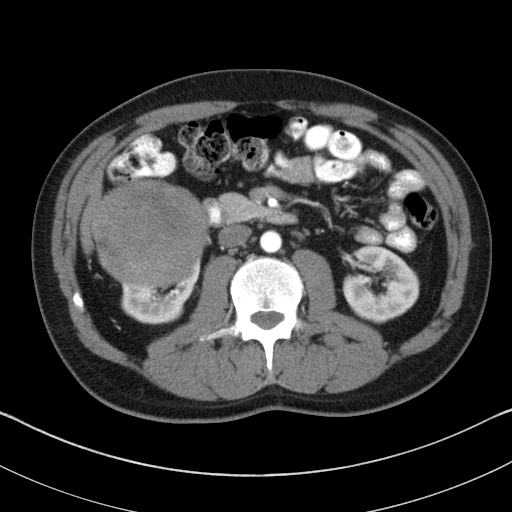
Picture 1: Arterial-phase CT, axial slice, soft-tissue window (W 400, L 50).
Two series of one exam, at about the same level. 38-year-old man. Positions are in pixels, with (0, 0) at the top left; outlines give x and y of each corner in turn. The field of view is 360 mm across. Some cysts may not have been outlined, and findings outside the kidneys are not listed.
[{"finding": "tumor in the right kidney", "details": "8.5 cm in long axis, mean 60 HU", "outline": "<outline>141 180 161 180 186 189 198 199 207 214 209 241 190 276 164 287 133 287 119 283 102 268 92 232 91 219 95 205 114 188</outline>"}, {"finding": "right kidney", "details": "mean 125 HU", "outline": "<outline>199 261 199 272 194 288 177 319 153 324 141 322 125 313 120 304 122 284 146 289 170 286 164 290 165 293 173 288 173 285 190 276</outline>"}, {"finding": "left kidney", "details": "5.6 × 5.1 cm, about 125 HU", "outline": "<outline>366 246 383 247 395 253 415 272 418 281 418 294 414 304 402 314 381 322 357 316 342 290 344 277 357 273 373 278 370 286 372 291 379 293 385 290 385 278 381 273 354 269 351 266 354 253</outline>"}]
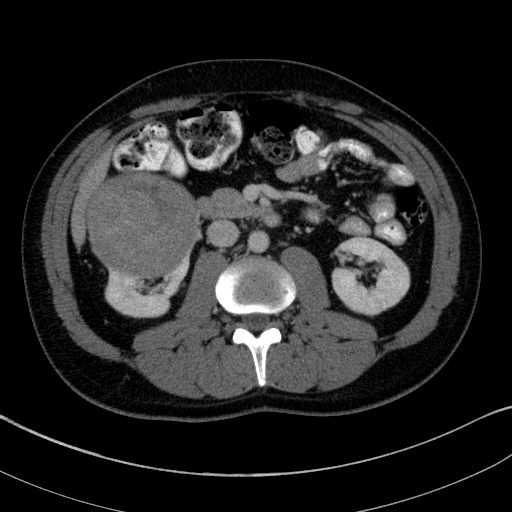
Picture 2: Contrast-enhanced CT (venous phase), axial slice, soft-tissue window (W 450, L 110), mean of 3 thin slices.
[{"finding": "tumor in the right kidney", "details": "8.3 × 7.5 cm, about 80 HU", "outline": "<outline>134 174 157 175 180 184 193 197 198 216 199 237 172 272 154 278 129 276 104 266 93 253 88 239 85 214 87 203 93 192 109 178</outline>"}, {"finding": "right kidney", "outline": "<outline>191 250 187 273 178 291 172 296 169 309 163 315 153 318 125 316 118 313 104 299 104 287 109 273 107 268 129 277 156 278 155 282 158 283 162 279 159 277 172 272</outline>"}, {"finding": "left kidney", "details": "5.8 × 5.1 cm, mean 175 HU", "outline": "<outline>364 237 382 243 404 261 409 270 410 285 403 298 379 314 371 316 356 313 340 301 334 290 332 274 340 265 338 247 351 238</outline>"}]
The tumor in the right kidney measures 60 HU on picture 1 (arterial phase) and 80 HU on picture 2 (venous phase).
The tumor in the right kidney proved to be chromophobe RCC.